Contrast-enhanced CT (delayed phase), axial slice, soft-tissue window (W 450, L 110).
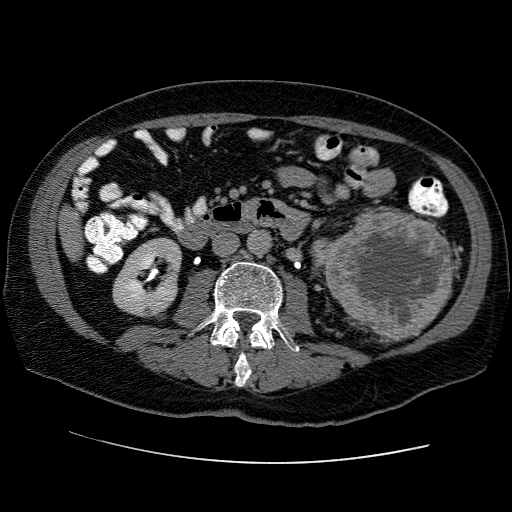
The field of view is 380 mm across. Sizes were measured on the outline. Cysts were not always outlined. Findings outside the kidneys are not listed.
FINDINGS:
1. The picture shows the right kidney, 64 × 46 mm, about 165 HU.
2. The picture shows the left kidney, 22 × 11 mm, about 100 HU.
3. A mass in the left kidney is seen (102 × 97 mm, mean 65 HU).
IMPRESSION: The mass in the left kidney proved to be clear cell renal cell carcinoma.